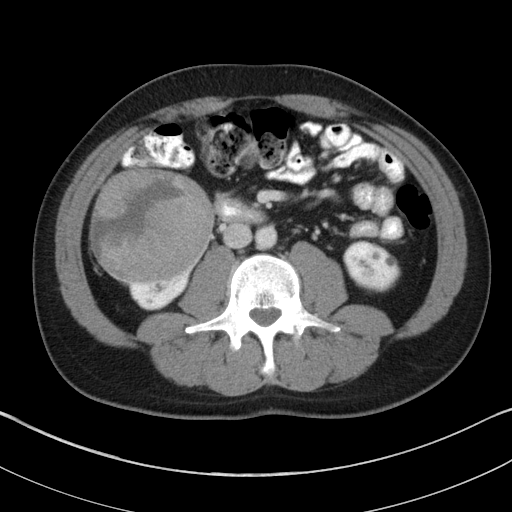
Picture 1: Contrast-enhanced CT (venous phase), axial slice, soft-tissue window (W 400, L 50).
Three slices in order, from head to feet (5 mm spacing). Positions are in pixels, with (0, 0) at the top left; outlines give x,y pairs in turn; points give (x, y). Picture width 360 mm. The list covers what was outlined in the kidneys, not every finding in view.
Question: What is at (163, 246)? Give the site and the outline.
Answer: Tumor in the right kidney, 91 × 84 mm, averaging 70 HU; outline (129,170,169,171,189,177,205,191,212,208,213,223,206,249,194,266,170,281,125,284,103,270,91,250,90,228,98,194,112,176).
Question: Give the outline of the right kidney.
Answer: Outline (194,266,185,289,165,306,146,309,132,299,127,285,170,282), about 165 HU.
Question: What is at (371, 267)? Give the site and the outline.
Answer: Left kidney, 42 mm in long axis, mean 155 HU; outline (357,241,366,241,384,248,389,254,384,259,387,265,391,267,397,263,399,268,399,275,393,286,377,291,356,284,343,260,347,247).
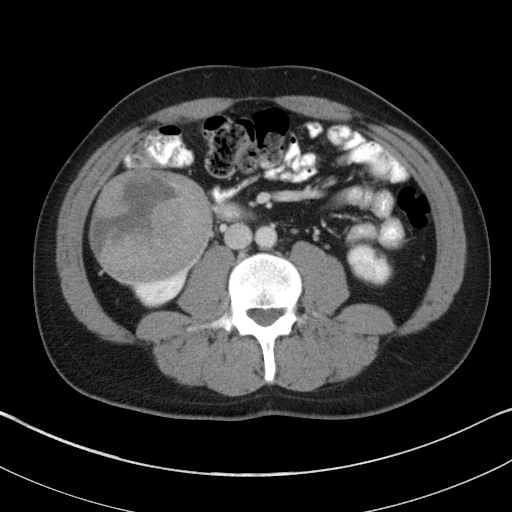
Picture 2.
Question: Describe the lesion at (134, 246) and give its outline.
Answer: Tumor in the right kidney, 90 mm in long axis, mean 65 HU; outline (142,171,170,172,195,181,208,199,212,220,211,236,202,255,193,265,163,281,132,285,120,283,103,271,91,247,90,227,97,199,104,184,120,174).
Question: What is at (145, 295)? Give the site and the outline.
Answer: Right kidney, mean 165 HU; outline (192,266,181,291,174,299,160,306,143,305,130,287,163,282).
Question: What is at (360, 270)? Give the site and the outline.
Answer: Left kidney, 35 × 24 mm; outline (357,244,367,244,385,255,393,271,385,284,374,285,354,275,347,258,350,247).
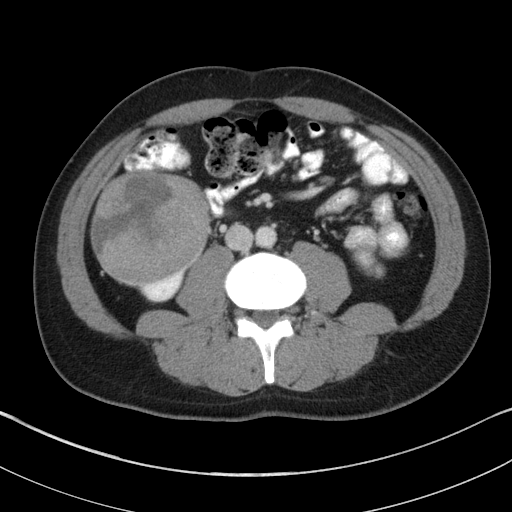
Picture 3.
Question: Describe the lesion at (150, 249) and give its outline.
Answer: Tumor in the right kidney, 90 × 82 mm, averaging 60 HU; outline (155,172,189,179,201,190,210,219,210,231,202,253,188,267,160,281,136,287,120,283,104,271,91,239,95,208,104,187,111,180,128,174).
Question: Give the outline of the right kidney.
Answer: Outline (188,268,184,274,181,284,176,294,166,301,148,301,138,289,138,287,160,282), mean 175 HU.
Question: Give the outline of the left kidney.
Answer: Outline (361,254,368,254,382,264,384,269,383,276,377,277,365,273,359,268,355,258), 23 × 12 mm, averaging 60 HU.
Tissue diagnosis of the tumor in the right kidney: chromophobe RCC.